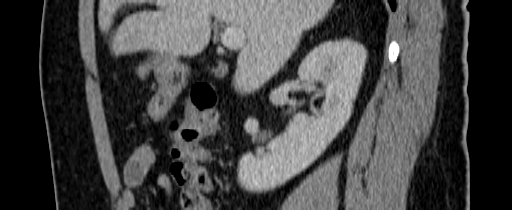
Sagittal reformat of a contrast-enhanced CT, soft-tissue window (W 350, L 50).
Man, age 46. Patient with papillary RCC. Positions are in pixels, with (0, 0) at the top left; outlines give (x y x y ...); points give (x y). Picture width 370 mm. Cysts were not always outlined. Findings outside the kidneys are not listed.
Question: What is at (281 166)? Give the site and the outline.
Answer: Right kidney, mean 95 HU; outline (352 39 364 47 366 56 352 110 346 123 319 156 298 173 269 190 246 189 239 178 239 163 243 155 262 148 270 138 282 131 294 111 290 104 293 100 300 103 296 109 305 113 309 112 311 105 318 108 321 104 322 97 311 98 311 94 295 90 294 87 299 66 307 53 324 41).